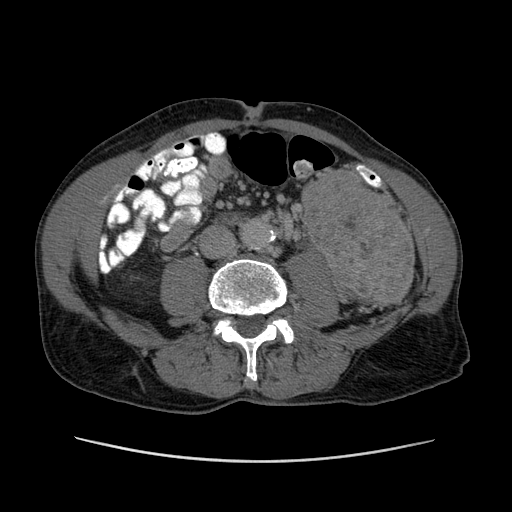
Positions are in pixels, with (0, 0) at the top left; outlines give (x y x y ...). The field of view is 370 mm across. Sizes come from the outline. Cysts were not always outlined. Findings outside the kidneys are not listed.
FINDINGS: The picture shows a mass in the left kidney, 111 × 69 mm; outline (343 169 354 172 364 186 379 193 388 193 398 203 399 213 411 233 414 248 413 277 407 295 401 303 380 307 364 304 351 299 335 289 331 270 322 254 310 244 302 220 304 209 301 196 303 187 323 171).
IMPRESSION: Pathology of the mass in the left kidney: clear cell renal cell carcinoma.
Contrast-enhanced CT (delayed phase), axial slice, soft-tissue window (W 450, L 110).